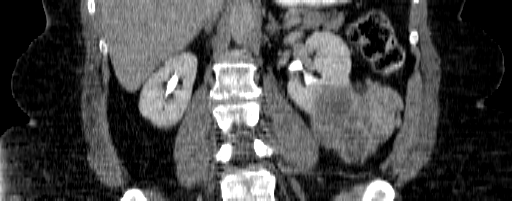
Delayed-phase CT, coronal reformat, soft-tissue window (W 400, L 90).
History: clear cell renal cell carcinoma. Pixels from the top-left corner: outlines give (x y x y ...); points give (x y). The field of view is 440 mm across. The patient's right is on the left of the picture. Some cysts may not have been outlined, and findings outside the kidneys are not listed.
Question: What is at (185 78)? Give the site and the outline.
Answer: Right kidney, 71 × 42 mm, mean 165 HU; outline (190 52 197 62 188 104 175 124 158 127 140 113 138 106 141 88 149 75 171 56).
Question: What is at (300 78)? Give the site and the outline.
Answer: Left kidney, 74 × 60 mm; outline (295 29 302 30 304 40 313 32 328 29 345 41 348 47 351 86 349 83 324 85 317 90 305 112 297 107 287 92 289 77 283 54 290 48 284 41).
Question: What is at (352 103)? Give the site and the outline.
Answer: Mass in the left kidney, 83 × 73 mm, about 70 HU; outline (326 84 347 84 354 90 364 90 372 84 384 84 396 91 401 99 402 107 395 117 398 125 362 162 359 160 346 162 337 152 319 144 313 136 308 111 317 90).